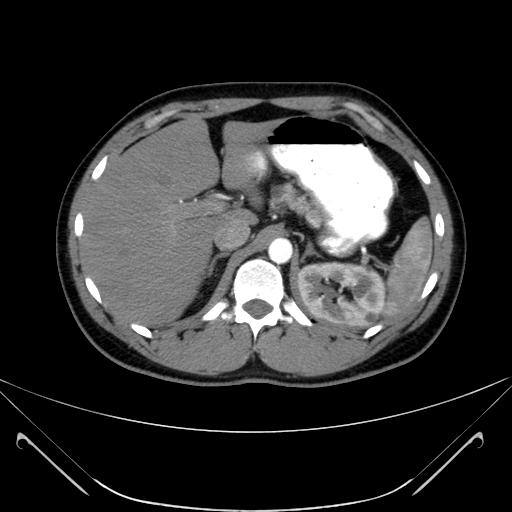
Picture 1: Contrast-enhanced CT (arterial phase), axial slice, soft-tissue window (W 350, L 50), mean of 3 thin slices.
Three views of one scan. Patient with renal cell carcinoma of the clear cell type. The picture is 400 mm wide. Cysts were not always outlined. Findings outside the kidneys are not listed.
Left kidney: 7.2 × 5.0 cm. Cyst in the upper pole of the left kidney: 1.0 × 0.8 cm.
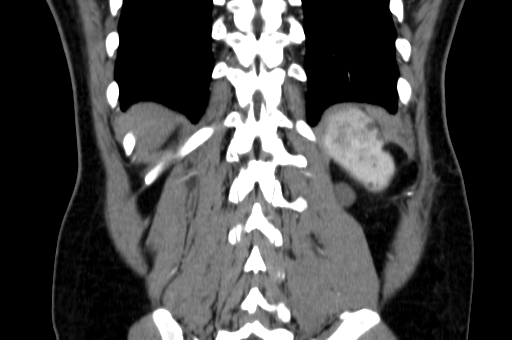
Picture 2: Contrast-enhanced CT (arterial phase), coronal reformat, soft-tissue window (W 350, L 50).
A cyst in the lower pole of the left kidney is seen (2.0 × 1.5 cm). The picture shows the left kidney, 7.7 × 4.6 cm. A cyst in the upper pole of the left kidney is seen (0.9 × 0.6 cm).
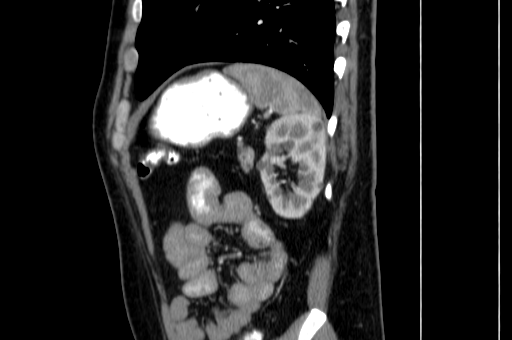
Picture 3: Contrast-enhanced CT (arterial phase), sagittal reformat, soft-tissue window (W 350, L 50).
Left kidney: 8.5 × 5.1 cm. A cyst in the upper pole of the left kidney is seen (1.0 × 0.7 cm).
Whole cyst in the upper pole of the left kidney: 1.0 × 0.8 × 0.8 cm (long axis, short axis, height); volume about 0.3 mL.